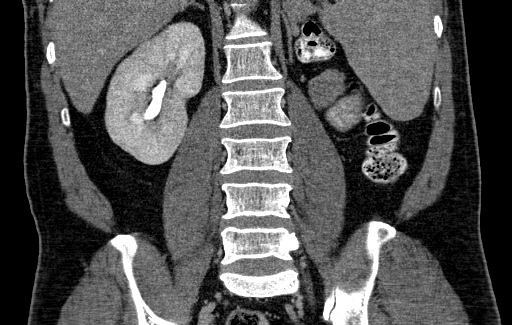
Delayed-phase CT, coronal reformat, soft-tissue window (W 450, L 110).
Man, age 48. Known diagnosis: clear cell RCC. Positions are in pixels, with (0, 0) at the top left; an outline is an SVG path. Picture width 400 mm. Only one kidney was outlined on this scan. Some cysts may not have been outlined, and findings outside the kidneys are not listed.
Right kidney: 117 × 66 mm, about 185 HU; outline M191 22L198 27L204 41V72L199 92L186 102V126L172 156L158 164L144 163L117 145L109 135L105 120L109 84L118 65L143 42L153 38L173 23Z.